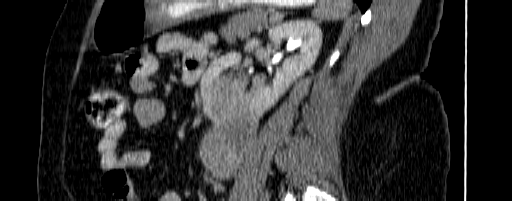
Delayed-phase CT, sagittal reformat, soft-tissue window (W 400, L 90).
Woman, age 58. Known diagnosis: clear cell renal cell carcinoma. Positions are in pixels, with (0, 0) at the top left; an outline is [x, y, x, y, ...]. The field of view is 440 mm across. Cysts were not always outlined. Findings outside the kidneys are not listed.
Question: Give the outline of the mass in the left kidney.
Answer: Outline [224, 73, 235, 73, 246, 79, 247, 89, 255, 94, 261, 114, 257, 122, 256, 139, 244, 155, 235, 176, 220, 180, 203, 166, 198, 155, 203, 135, 212, 123, 205, 112, 210, 101, 210, 85, 216, 76], 94 mm in long axis, mean 85 HU.
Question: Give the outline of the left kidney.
Answer: Outline [306, 17, 318, 23, 322, 32, 322, 42, 316, 60, 263, 115, 255, 94, 250, 89, 250, 82, 248, 83, 246, 79, 234, 72, 223, 72, 213, 79, 208, 91, 209, 101, 204, 112, 200, 82, 212, 59, 232, 50, 241, 53, 243, 57, 246, 41, 257, 38, 265, 46, 268, 30, 286, 20].